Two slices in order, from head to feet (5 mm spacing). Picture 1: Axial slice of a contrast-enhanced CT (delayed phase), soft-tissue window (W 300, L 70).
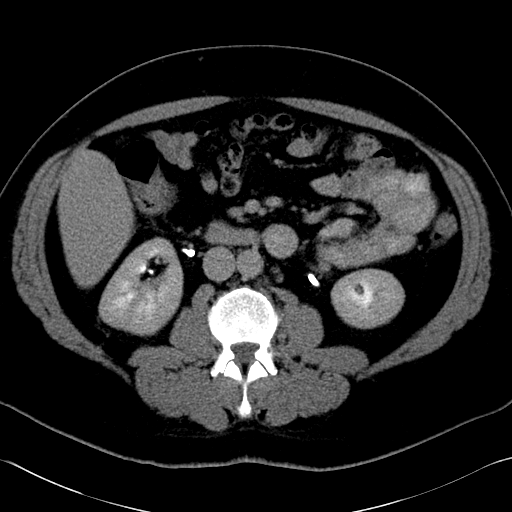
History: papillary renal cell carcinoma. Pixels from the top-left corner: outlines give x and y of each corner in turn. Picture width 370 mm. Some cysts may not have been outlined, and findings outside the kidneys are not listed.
FINDINGS:
1. The picture shows the right kidney, 7.5 cm in long axis, mean 90 HU; <outline>158 237 168 240 174 248 183 272 181 301 172 318 156 333 144 336 104 323 99 317 99 303 107 283 123 260 147 240</outline>.
2. Left kidney: 5.5 × 4.4 cm; <outline>366 268 392 274 402 284 405 296 394 318 372 328 353 327 340 320 330 296 338 278</outline>.
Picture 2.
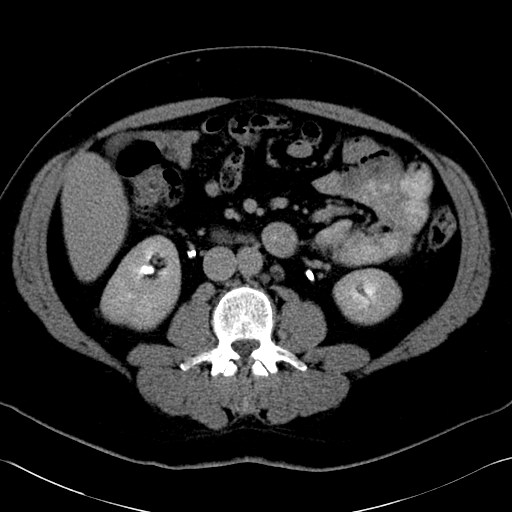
FINDINGS:
1. Right kidney: 7.4 × 5.1 cm, averaging 95 HU; <outline>159 235 165 237 174 245 181 267 180 292 173 308 156 328 150 330 136 330 126 325 111 323 105 320 100 309 101 298 109 279 121 258 133 247 148 237</outline>.
2. Left kidney: 5.1 cm in long axis; <outline>374 268 386 272 398 284 401 301 389 316 368 325 353 323 347 320 335 302 332 292 334 284 352 271</outline>.